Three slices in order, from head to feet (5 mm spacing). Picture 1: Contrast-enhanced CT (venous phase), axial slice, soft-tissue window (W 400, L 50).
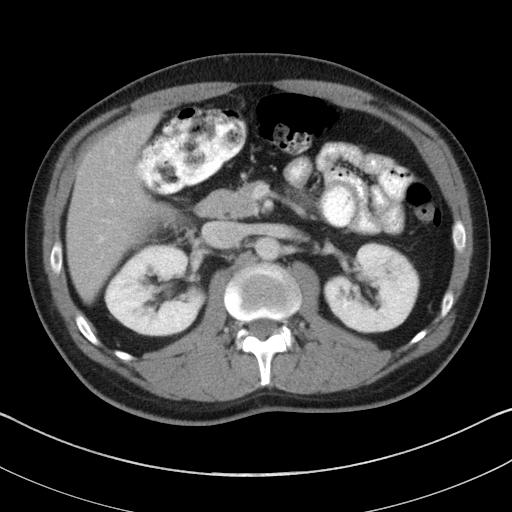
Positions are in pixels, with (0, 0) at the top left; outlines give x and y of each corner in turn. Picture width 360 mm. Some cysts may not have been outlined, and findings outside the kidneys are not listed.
Right kidney: 7.2 cm in long axis; <outline>149 244 172 244 185 252 197 282 205 293 204 303 187 329 176 334 150 336 136 333 113 318 104 302 104 291 110 279 127 258</outline>. The left kidney is seen (6.8 × 6.3 cm); <outline>367 243 394 248 411 262 419 281 410 313 393 329 365 333 351 329 334 316 323 292 327 279 342 273 358 247</outline>.
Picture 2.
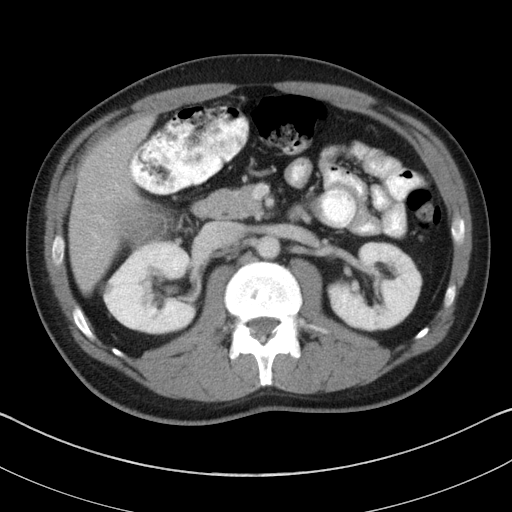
Outer part of the tumor in the right kidney: 3.5 × 3.2 cm; <outline>142 203 153 204 166 215 165 220 167 223 163 237 164 240 151 241 135 247 127 238 124 228 120 224 120 219 127 209</outline>. The right kidney is seen (7.0 × 6.6 cm); <outline>174 241 188 253 193 268 195 313 193 319 183 329 164 334 149 334 129 329 109 314 103 301 102 294 112 288 107 282 134 248 152 242</outline>. Left kidney: 6.8 cm in long axis; <outline>369 242 384 242 395 245 412 258 421 277 419 294 410 313 398 324 380 330 357 329 344 322 335 314 328 298 327 287 340 278 347 278 344 270 356 257 359 247</outline>.
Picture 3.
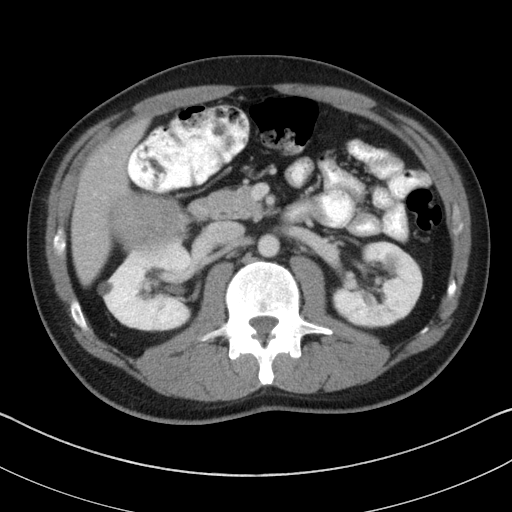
The picture shows the right kidney, 7.2 × 6.3 cm; <outline>181 241 189 252 195 270 192 277 182 284 185 290 182 295 189 298 186 303 191 311 189 321 176 329 154 332 133 329 119 323 110 314 102 297 113 289 112 283 108 281 127 253 158 256 168 245</outline>. The edge of the tumor in the right kidney is seen (5.5 cm in long axis); <outline>133 193 171 197 186 215 185 235 181 240 168 245 158 255 126 252 112 233 112 211 119 199</outline>. The left kidney is seen (6.7 × 5.7 cm); <outline>382 241 395 244 417 262 421 273 421 289 412 309 403 318 384 326 360 326 338 315 332 299 342 277 350 271 359 283 370 287 375 276 387 275 380 262 374 263 365 277 355 267 354 262 362 260 363 247</outline>.